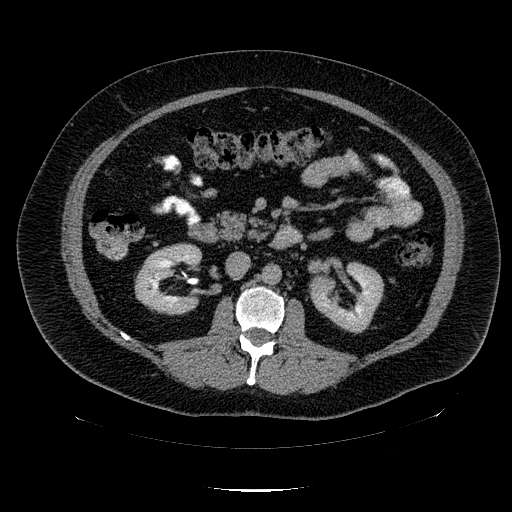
Picture 1: Contrast-enhanced CT, axial slice, soft-tissue window (W 360, L 60).
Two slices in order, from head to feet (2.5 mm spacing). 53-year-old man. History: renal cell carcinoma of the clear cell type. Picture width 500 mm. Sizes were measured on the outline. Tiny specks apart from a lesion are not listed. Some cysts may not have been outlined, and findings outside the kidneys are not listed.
The right kidney is seen (79 mm in long axis). A mass in the upper pole of the left kidney is seen (28 mm in long axis). The picture shows the left kidney (part 1 of 2), 6 mm in long axis. The left kidney (part 2 of 2) is seen.
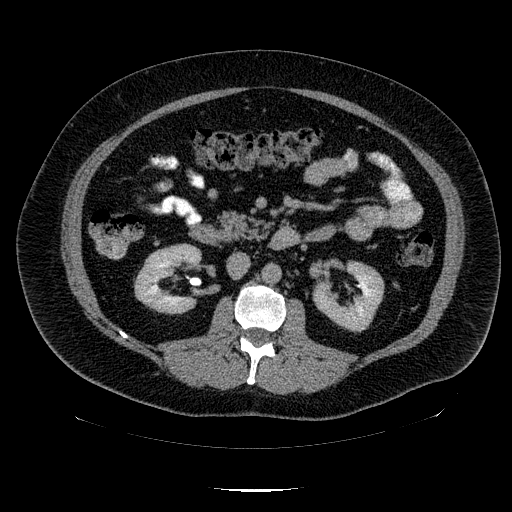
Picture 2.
The picture shows the right kidney, 79 × 68 mm. Outer part of the mass in the upper pole of the left kidney: 21 mm in long axis. Left kidney (part 1 of 2): 10 mm in long axis. The picture shows the left kidney (part 2 of 2).